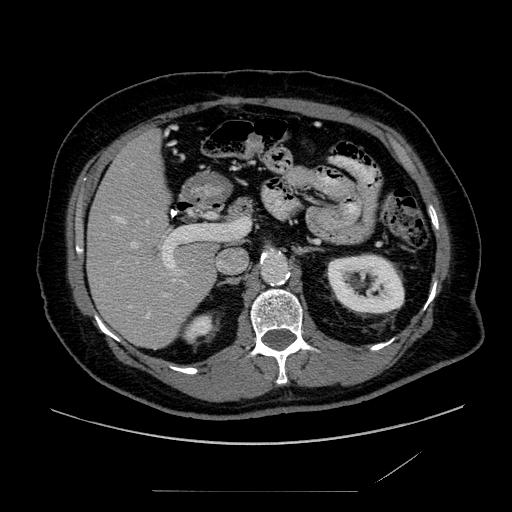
Picture 1: Contrast-enhanced CT, axial slice, soft-tissue window (W 400, L 90).
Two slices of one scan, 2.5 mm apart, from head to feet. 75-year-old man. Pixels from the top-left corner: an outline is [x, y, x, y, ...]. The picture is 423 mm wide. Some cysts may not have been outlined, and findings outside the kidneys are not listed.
[{"finding": "right kidney", "details": "3.1 cm in long axis, mean 140 HU", "outline": "[206, 313, 211, 313, 212, 326, 209, 333, 198, 337, 192, 343, 187, 342, 183, 339, 183, 331, 187, 323, 194, 316]"}, {"finding": "left kidney", "details": "7.0 cm in long axis", "outline": "[373, 254, 390, 261, 402, 282, 403, 303, 398, 309, 382, 313, 349, 310, 337, 300, 330, 286, 330, 261]"}]
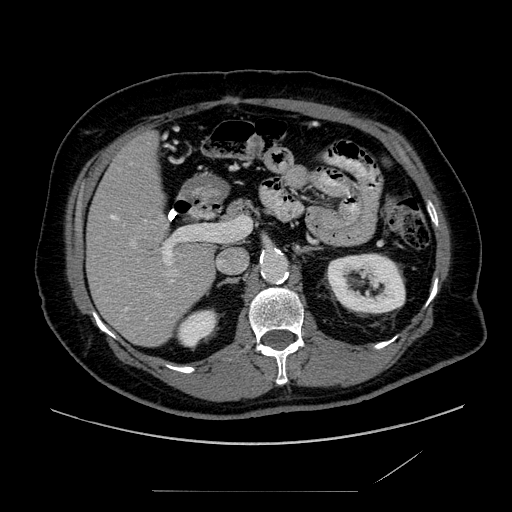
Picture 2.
[{"finding": "right kidney", "details": "4.0 × 2.5 cm, averaging 170 HU", "outline": "[210, 309, 215, 311, 217, 320, 210, 335, 191, 348, 184, 347, 178, 343, 176, 332, 179, 323, 193, 311]"}, {"finding": "left kidney", "details": "7.1 cm in long axis", "outline": "[362, 253, 377, 253, 396, 262, 402, 276, 405, 289, 404, 303, 397, 309, 380, 313, 353, 311, 344, 307, 330, 287, 327, 270, 330, 261]"}]